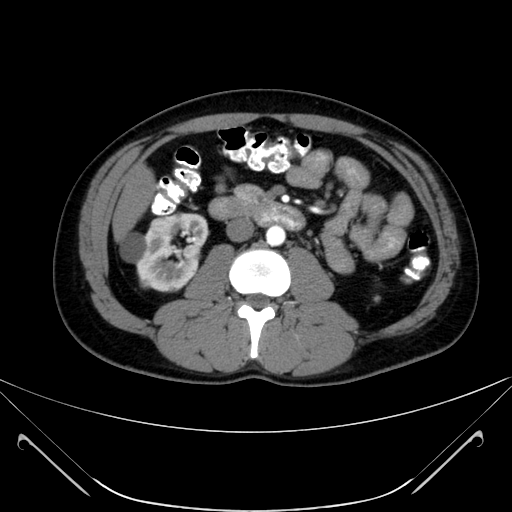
Picture 1: Arterial-phase CT, axial slice, soft-tissue window (W 350, L 50), mean of 3 thin slices.
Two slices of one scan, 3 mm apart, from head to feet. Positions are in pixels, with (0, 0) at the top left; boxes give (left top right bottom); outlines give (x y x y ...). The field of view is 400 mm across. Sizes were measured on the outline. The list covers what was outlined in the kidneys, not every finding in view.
Right renal cyst: 25 × 21 mm; outline (130 232 136 232 144 235 146 243 146 250 142 258 134 263 123 259 120 251 121 242 125 235). Right kidney: 70 × 52 mm; outline (179 212 201 215 208 232 200 253 196 255 199 259 198 267 191 279 180 289 164 292 150 287 147 277 139 279 135 264 146 250 144 235 151 221). Left kidney: 4 × 4 mm; box (374 296 379 300).
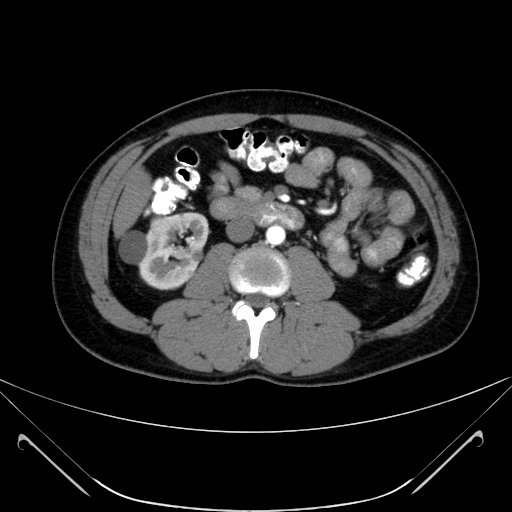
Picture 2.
Right renal cyst: 26 × 23 mm; outline (134 230 144 233 147 242 147 250 145 255 137 263 131 263 124 261 119 251 120 242 123 236 127 232). The right kidney is seen (70 × 49 mm); outline (181 212 202 214 207 222 208 234 202 251 197 249 191 253 192 259 199 263 193 275 173 289 163 290 145 283 139 275 136 264 148 250 145 234 151 220).